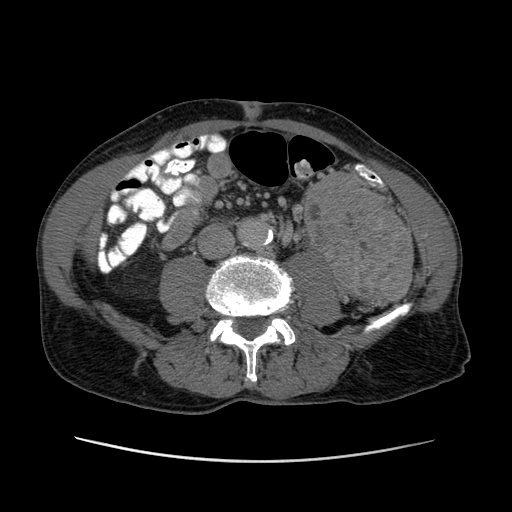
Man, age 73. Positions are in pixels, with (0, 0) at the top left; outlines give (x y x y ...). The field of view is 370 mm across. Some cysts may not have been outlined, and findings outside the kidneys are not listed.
Left renal mass: 108 mm in long axis, averaging 85 HU; outline (340 170 354 174 362 186 392 200 395 212 410 230 414 255 409 290 399 301 379 305 363 303 346 291 338 290 322 254 310 246 306 236 302 199 309 183 317 181 327 173).
Pathology of the left renal mass: clear cell renal cell carcinoma.
Delayed-phase CT, axial slice, soft-tissue window (W 450, L 110).